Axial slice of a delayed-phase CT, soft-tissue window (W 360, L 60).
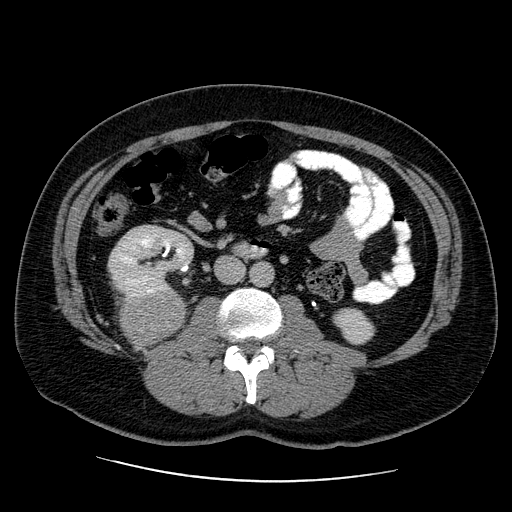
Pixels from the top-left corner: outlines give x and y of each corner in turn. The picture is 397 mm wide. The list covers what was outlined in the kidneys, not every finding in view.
The picture shows the right kidney, 71 mm in long axis; <outline>156 224 179 231 191 239 193 255 190 268 184 275 174 272 167 275 166 280 172 288 124 298 112 287 106 267 109 253 118 239 134 226</outline>. Region outlined for the mass in the right kidney: <outline>168 288 176 290 186 306 184 325 175 334 139 350 133 349 123 335 118 319 124 298</outline>. Left kidney: 35 × 26 mm; <outline>351 308 363 311 374 328 373 336 364 343 355 344 349 342 342 336 339 328 333 322 332 318 335 311</outline>.